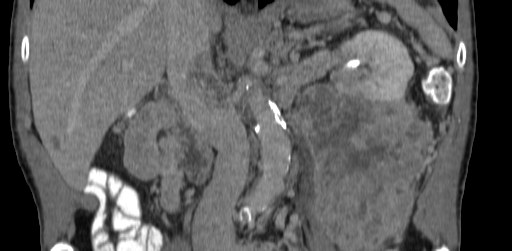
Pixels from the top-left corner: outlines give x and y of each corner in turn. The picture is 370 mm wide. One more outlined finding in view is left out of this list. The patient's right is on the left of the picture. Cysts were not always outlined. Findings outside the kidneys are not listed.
FINDINGS: The picture shows the left kidney, 67 × 46 mm, mean 140 HU; <outline>378 29 390 33 404 42 413 62 413 72 403 98 381 98 362 87 339 87 335 82 329 82 328 73 324 75 327 55 323 52 333 49 359 31</outline>.
Coronal reformat of a delayed-phase CT, soft-tissue window (W 450, L 110).